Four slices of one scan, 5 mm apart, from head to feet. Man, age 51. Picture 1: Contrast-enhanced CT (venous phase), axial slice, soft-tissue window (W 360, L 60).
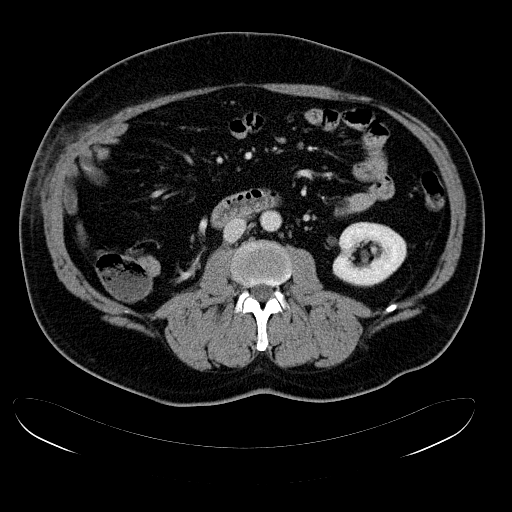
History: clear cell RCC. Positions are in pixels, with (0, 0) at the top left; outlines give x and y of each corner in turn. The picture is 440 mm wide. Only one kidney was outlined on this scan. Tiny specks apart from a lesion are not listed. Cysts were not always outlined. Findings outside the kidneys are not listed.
Left kidney: 68 mm in long axis; <outline>353 223 385 225 397 232 406 244 406 256 401 264 377 284 350 284 333 273 333 261 340 252 340 235</outline>.
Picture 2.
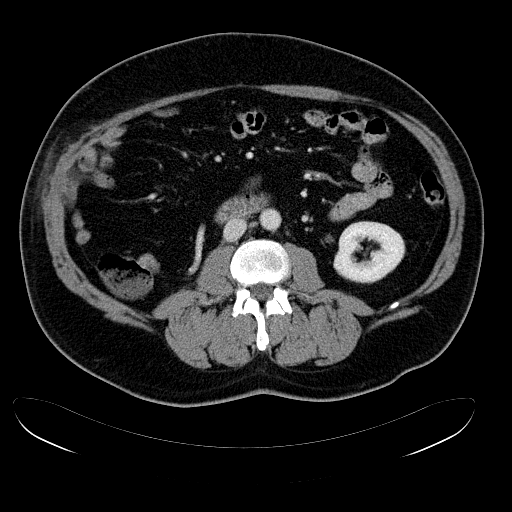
The left kidney is seen (65 mm in long axis, mean 165 HU); <outline>361 221 386 224 400 234 405 248 401 261 394 270 370 283 357 282 343 277 333 267 341 233 349 224</outline>.
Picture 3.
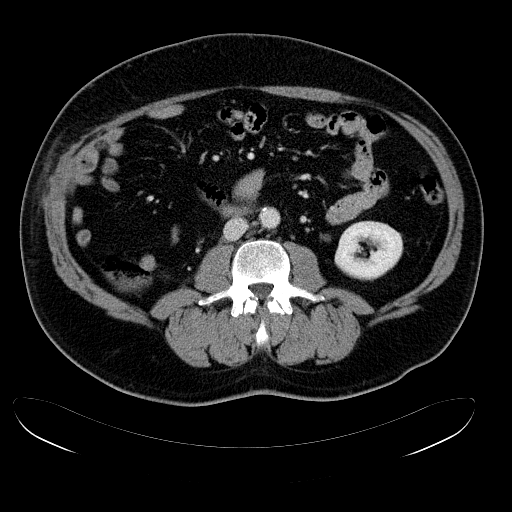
The left kidney is seen (63 × 51 mm); <outline>362 221 386 223 401 236 401 257 391 269 373 279 349 276 340 270 334 261 342 232 350 225</outline>.
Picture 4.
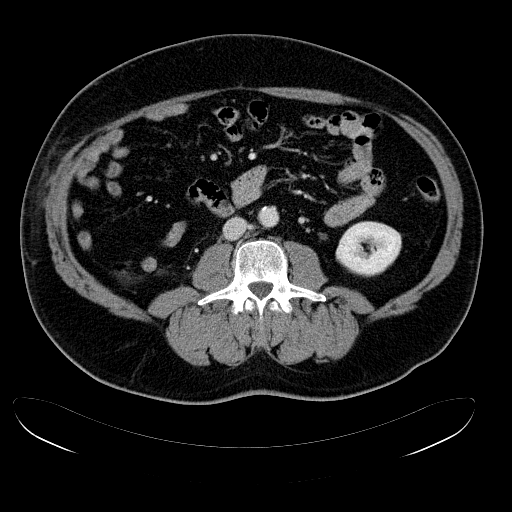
The picture shows the left kidney, 60 × 48 mm; <outline>364 221 384 223 397 230 401 237 401 249 393 263 385 270 371 276 362 276 347 270 335 257 335 251 344 231 355 223</outline>.